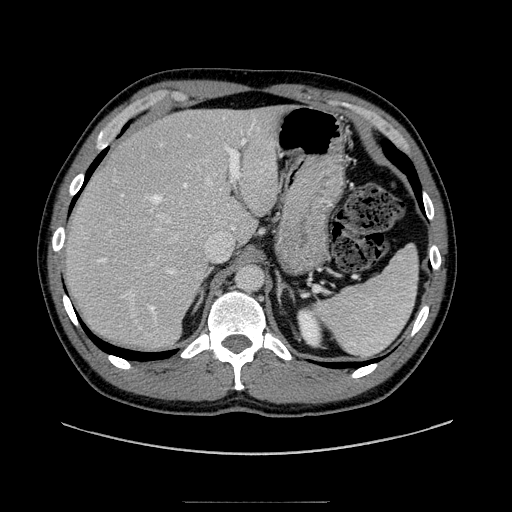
TECHNIQUE: Axial slice of a contrast-enhanced CT, soft-tissue window (W 360, L 60).
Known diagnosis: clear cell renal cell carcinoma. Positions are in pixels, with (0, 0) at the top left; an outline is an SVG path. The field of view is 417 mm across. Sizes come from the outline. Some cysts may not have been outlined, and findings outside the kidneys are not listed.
FINDINGS: Left kidney: 3.5 × 1.9 cm, about 150 HU; outline M306 308L309 309L319 322L322 334L320 346L314 347L309 345L301 337L297 323L298 309Z.